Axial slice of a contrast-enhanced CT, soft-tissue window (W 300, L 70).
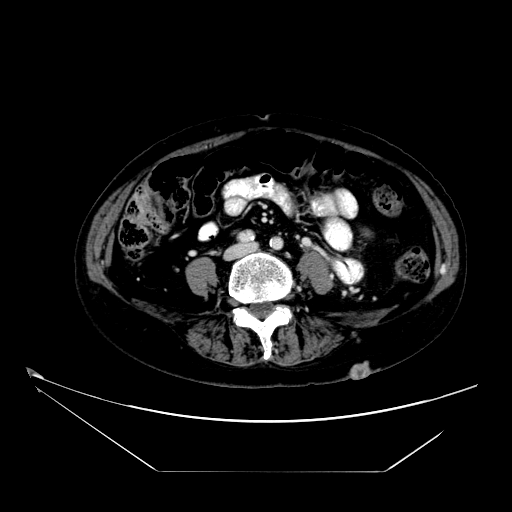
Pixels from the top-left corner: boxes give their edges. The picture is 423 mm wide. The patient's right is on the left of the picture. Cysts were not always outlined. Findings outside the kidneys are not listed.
- Left kidney: 8 mm in long axis; box (left=363, top=229, right=370, bottom=236)